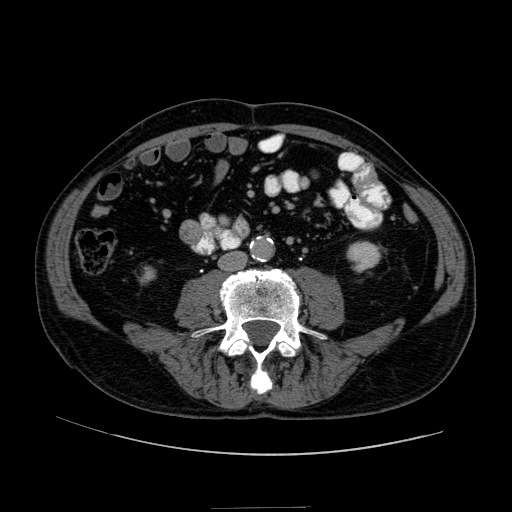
Picture 1: Axial slice of a contrast-enhanced CT, soft-tissue window (W 450, L 110).
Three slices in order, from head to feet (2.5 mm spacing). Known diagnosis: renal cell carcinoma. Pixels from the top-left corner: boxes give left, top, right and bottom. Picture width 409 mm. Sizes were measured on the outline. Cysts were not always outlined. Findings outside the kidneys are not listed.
| Finding | Details | Position |
|---|---|---|
| Right kidney | 17 × 13 mm | <box>138 266 156 284</box> |
| Left kidney | 29 mm in long axis | <box>346 240 381 272</box> |
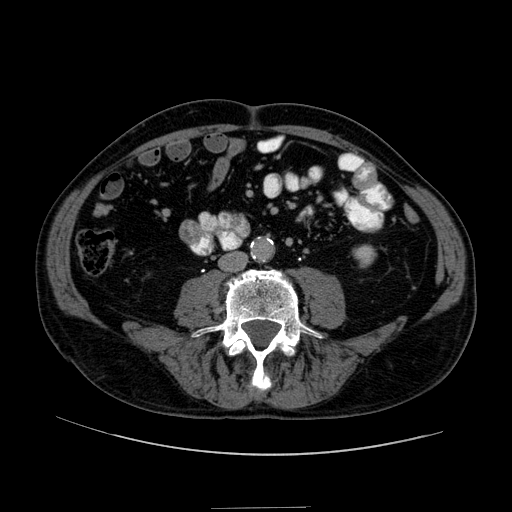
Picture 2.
- Left kidney: 21 × 20 mm; <box>351 244 376 268</box>
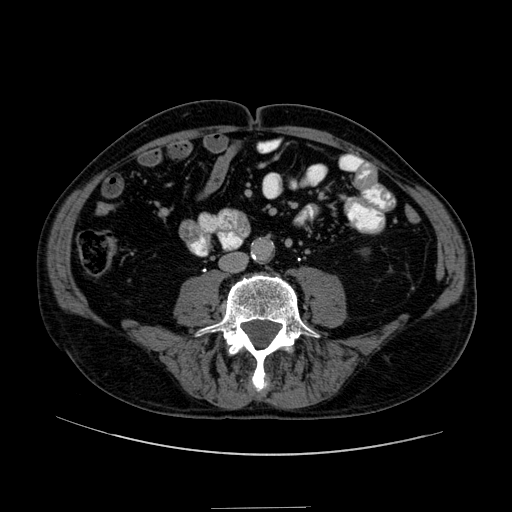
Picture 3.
- Left kidney: 8 × 6 mm; <box>360 248 369 255</box>